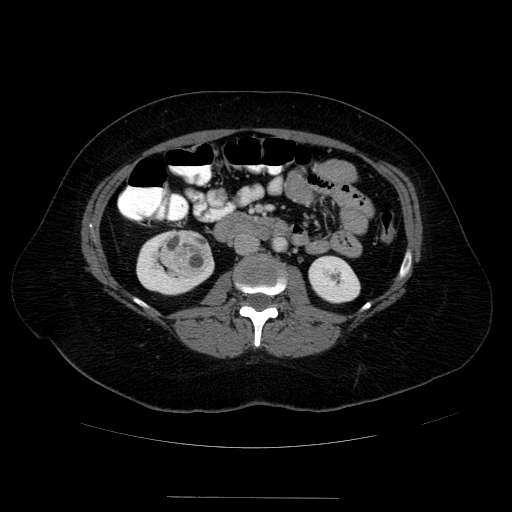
Picture 1: Contrast-enhanced CT, axial slice, soft-tissue window (W 450, L 110).
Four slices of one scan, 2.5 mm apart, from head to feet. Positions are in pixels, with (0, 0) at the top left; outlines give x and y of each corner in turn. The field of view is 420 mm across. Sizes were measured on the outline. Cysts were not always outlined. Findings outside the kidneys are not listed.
- Right kidney: averaging 210 HU; <outline>170 230 179 230 166 238 159 253 161 261 172 272 180 277 191 278 197 275 212 257 214 263 213 271 203 282 185 293 169 295 148 290 139 282 136 273 139 251 145 241</outline>
- Region outlined for the tumor in the lower pole of the right kidney: <outline>181 230 191 230 202 236 208 242 211 252 210 261 192 277 180 276 171 272 160 257 166 238</outline>
- Left kidney: 4.7 × 3.6 cm, averaging 220 HU; <outline>328 255 336 256 346 261 356 274 360 284 360 290 357 296 350 301 341 303 331 303 315 293 308 278 308 271 311 263 317 258</outline>
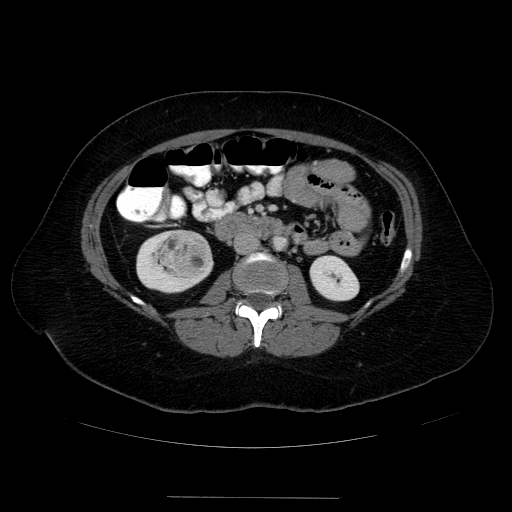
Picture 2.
- Right kidney: about 210 HU; <outline>168 230 177 230 165 240 160 259 177 276 188 279 196 277 212 259 213 263 204 280 178 293 163 293 147 288 139 280 135 266 141 244</outline>
- Region outlined for the tumor in the lower pole of the right kidney: <outline>178 230 196 232 208 242 211 261 196 276 188 278 178 276 161 260 161 251 166 239</outline>
- Left kidney: 4.5 × 3.4 cm, mean 220 HU; <outline>326 255 332 255 346 262 357 277 359 288 357 295 349 300 333 301 317 293 309 274 310 267 315 259</outline>
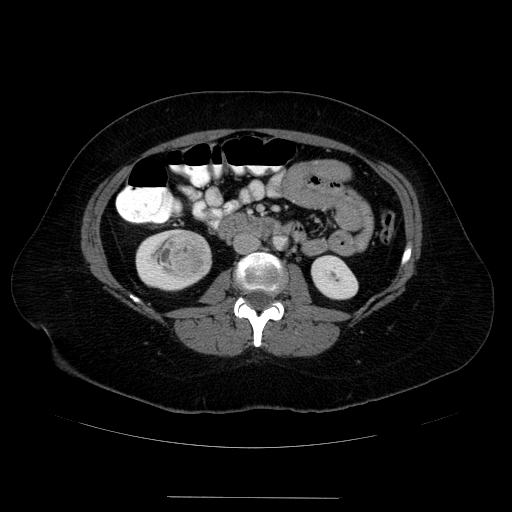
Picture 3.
- Right kidney: about 205 HU; <outline>166 230 179 230 166 241 161 252 162 261 172 272 180 278 188 279 205 273 210 266 208 273 197 282 175 291 148 286 139 278 135 265 135 253 141 241</outline>
- Region outlined for the tumor in the lower pole of the right kidney: <outline>180 230 195 232 208 243 211 263 206 272 197 276 184 278 178 276 162 259 162 251 166 242</outline>
- Left kidney: 4.4 cm in long axis, mean 220 HU; <outline>325 255 332 255 345 262 357 279 357 293 345 299 333 299 320 293 311 275 311 266 315 259</outline>
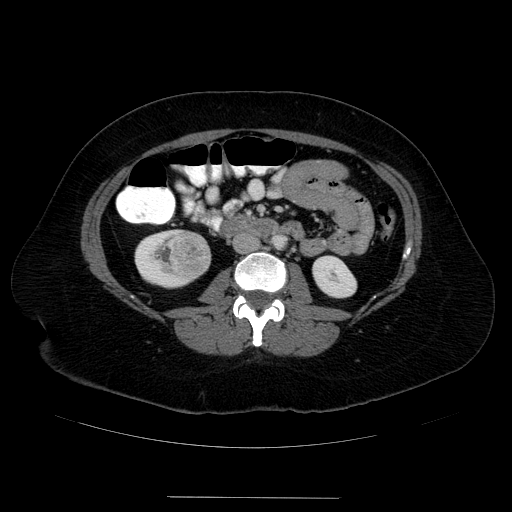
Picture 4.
- Right kidney: mean 205 HU; <outline>180 230 167 242 162 257 173 272 180 277 194 279 200 275 192 282 176 288 166 288 146 282 138 272 134 261 134 251 139 241 160 231</outline>
- Region outlined for the tumor in the lower pole of the right kidney: <outline>181 230 198 233 207 241 210 251 210 262 208 270 195 278 183 278 177 276 162 257 162 252 167 242</outline>
- Left kidney: 4.3 × 3.0 cm, averaging 220 HU; <outline>324 255 331 255 345 262 357 281 355 293 347 297 337 298 331 297 320 290 315 283 312 273 312 266 315 259</outline>
Pathology of the tumor in the lower pole of the right kidney: renal cell carcinoma of the clear cell type.